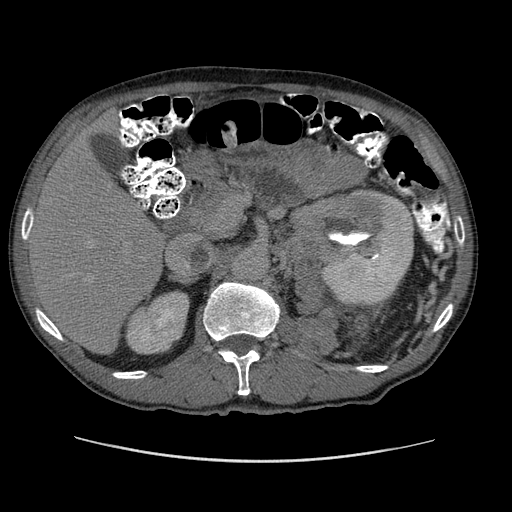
Picture 1: Axial slice of a delayed-phase CT, soft-tissue window (W 450, L 110).
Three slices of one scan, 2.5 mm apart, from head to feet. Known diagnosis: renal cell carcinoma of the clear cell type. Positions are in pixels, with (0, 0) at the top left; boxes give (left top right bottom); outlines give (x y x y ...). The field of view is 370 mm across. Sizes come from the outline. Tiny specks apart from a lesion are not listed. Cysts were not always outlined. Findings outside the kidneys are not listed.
[{"finding": "right kidney", "details": "57 mm in long axis, about 145 HU", "outline": "(181 291 187 294 189 306 184 331 169 350 161 353 140 354 129 348 126 340 126 327 135 309 167 292)"}, {"finding": "outer part of the mass in the left kidney", "details": "71 × 25 mm", "outline": "(314 211 332 220 323 234 325 258 312 280 320 298 319 309 307 307 296 291 291 240 303 222 316 218)"}, {"finding": "left kidney", "details": "87 × 80 mm", "outline": "(359 189 376 190 402 200 409 211 413 225 413 253 406 273 390 298 368 305 341 302 332 294 322 279 321 269 327 252 324 233 333 220 314 211 313 207 321 200 346 195)"}]
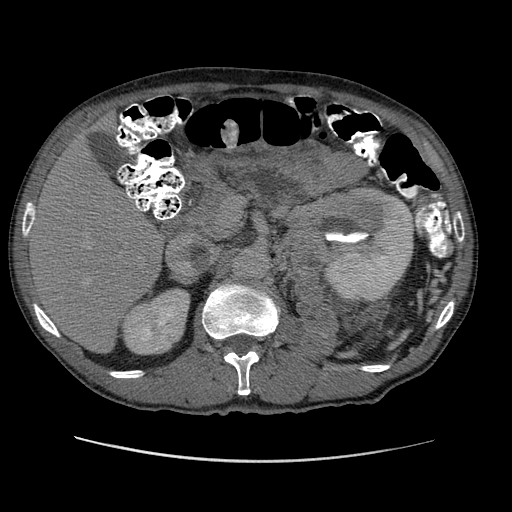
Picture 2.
[{"finding": "right kidney", "details": "60 × 40 mm, about 145 HU", "outline": "(170 289 187 291 190 302 185 329 181 338 170 350 159 354 142 355 126 347 121 328 127 313 135 305)"}, {"finding": "edge of the mass in the left kidney", "details": "81 × 27 mm", "outline": "(313 207 334 218 330 220 333 223 322 235 327 252 326 261 319 269 318 279 314 280 326 305 324 317 320 318 304 316 300 312 302 304 293 290 290 258 292 251 289 237 299 225 313 219)"}, {"finding": "left kidney", "details": "86 × 79 mm", "outline": "(356 188 375 188 401 198 410 211 413 225 412 254 403 277 387 297 368 302 339 297 325 280 323 269 328 252 323 235 331 228 335 218 312 206 332 194 346 193)"}]
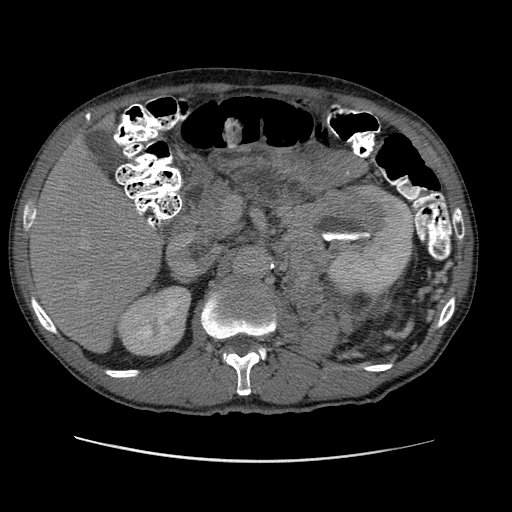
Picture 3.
[{"finding": "right kidney", "details": "63 × 44 mm, mean 150 HU", "outline": "(167 286 186 287 191 298 185 330 172 349 161 354 144 356 133 354 123 346 116 329 120 315 132 302)"}, {"finding": "edge of the mass in the left kidney (part 1 of 3)", "details": "97 × 60 mm", "outline": "(314 204 338 207 348 214 341 216 335 228 320 235 329 255 327 275 335 282 344 284 346 290 362 293 356 295 351 302 357 313 366 301 365 295 382 295 377 303 358 314 349 333 336 328 333 317 329 323 323 324 303 319 286 293 289 247 293 241 292 238 297 235 294 230 311 215)"}, {"finding": "edge of the mass in the left kidney (part 2 of 3)", "details": "4 mm in long axis", "box": "(344 189 348 192)"}, {"finding": "edge of the mass in the left kidney (part 3 of 3)", "details": "21 mm in long axis", "outline": "(357 207 379 207 382 213 382 218 381 223 379 224 373 224 371 222 365 219 362 214 357 218 354 217 354 215 360 213 357 209)"}, {"finding": "left kidney", "details": "84 mm in long axis, averaging 135 HU", "outline": "(372 184 401 198 407 204 413 227 410 258 400 276 385 293 373 295 348 290 344 284 335 282 327 274 330 256 325 248 329 243 325 242 324 245 321 235 335 228 341 216 349 215 338 206 329 207 327 203 319 203 329 192 342 190 347 193 347 188)"}]